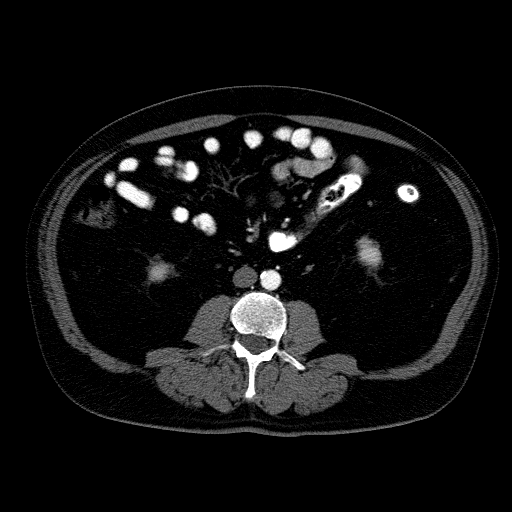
TECHNIQUE: Contrast-enhanced CT, axial slice, soft-tissue window (W 400, L 90).
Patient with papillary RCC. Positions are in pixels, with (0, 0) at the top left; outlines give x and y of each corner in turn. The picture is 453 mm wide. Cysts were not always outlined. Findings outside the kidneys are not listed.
FINDINGS:
1. The picture shows the right kidney, 23 mm in long axis, averaging 80 HU; <outline>159 263 169 265 170 272 163 280 154 281 148 279 148 270 154 265</outline>.
2. The left kidney is seen (30 mm in long axis); <outline>362 237 367 237 375 242 380 251 380 263 374 268 362 263 358 258 359 249 356 244 359 239</outline>.